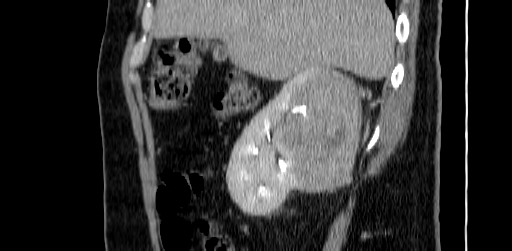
TECHNIQUE: Sagittal reformat of a contrast-enhanced CT (delayed phase), soft-tissue window (W 360, L 60).
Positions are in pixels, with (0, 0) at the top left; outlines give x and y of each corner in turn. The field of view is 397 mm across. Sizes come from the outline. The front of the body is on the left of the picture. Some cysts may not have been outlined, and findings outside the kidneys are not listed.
FINDINGS:
1. Right kidney: <outline>320 64 322 66 291 90 283 118 275 133 274 141 285 158 286 170 296 188 272 214 247 215 233 202 226 185 225 172 233 145 247 122 273 98 285 81 305 68</outline>.
2. Region outlined for the tumor in the right kidney: <outline>318 68 334 68 353 78 357 84 363 120 350 182 334 192 303 192 297 188 288 172 286 158 279 150 275 139 291 91</outline>.
IMPRESSION: Pathology of the tumor in the right kidney: renal cell carcinoma of the clear cell type.